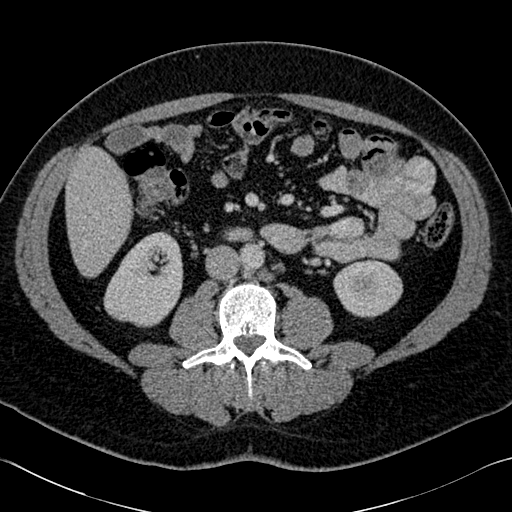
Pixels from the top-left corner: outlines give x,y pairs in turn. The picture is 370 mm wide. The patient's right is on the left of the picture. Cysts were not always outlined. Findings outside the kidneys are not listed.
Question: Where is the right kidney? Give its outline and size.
Answer: Outline (157,232,166,233,179,246,183,272,180,294,174,306,159,323,151,326,138,326,112,317,105,308,104,299,107,287,122,259,145,237), 7.3 × 5.0 cm.
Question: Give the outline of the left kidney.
Answer: Outline (365,260,377,260,388,265,402,283,402,293,398,300,387,310,372,317,360,317,349,311,341,304,333,285,335,276,342,269), 5.1 × 4.2 cm.
Axial slice of a contrast-enhanced CT, soft-tissue window (W 350, L 50).